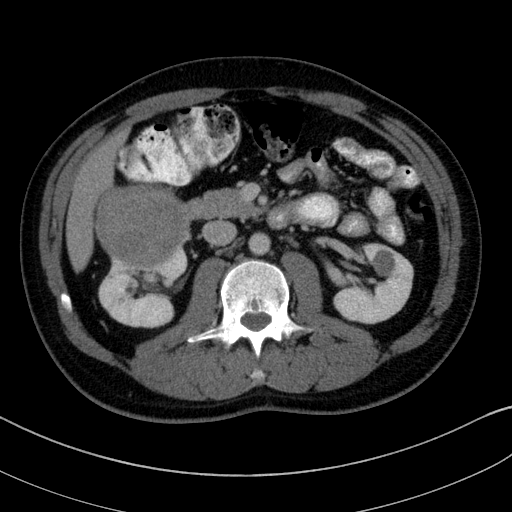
Picture 1: Axial slice of a venous-phase CT, soft-tissue window (W 450, L 110), mean of 3 thin slices.
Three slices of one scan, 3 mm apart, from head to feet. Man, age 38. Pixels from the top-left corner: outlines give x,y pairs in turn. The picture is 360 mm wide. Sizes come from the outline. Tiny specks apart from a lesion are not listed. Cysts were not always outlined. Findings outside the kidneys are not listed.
The right kidney is seen; outline (187,239,182,246,187,257,187,267,179,277,178,289,170,293,174,309,173,319,156,327,133,327,112,319,98,298,99,285,111,266,110,256,127,267,148,269,170,257). A mass in the right kidney is seen (69 mm in long axis, about 85 HU); outline (128,186,170,189,185,207,188,238,169,257,153,267,125,265,106,252,96,233,99,200,107,192). The left kidney is seen (averaging 170 HU); outline (368,243,390,247,410,261,413,269,412,287,402,308,394,315,373,323,344,318,333,302,344,275,349,273,357,276,365,288,371,291,375,283,394,270,394,254,386,249,375,252,371,266,363,251,363,246).
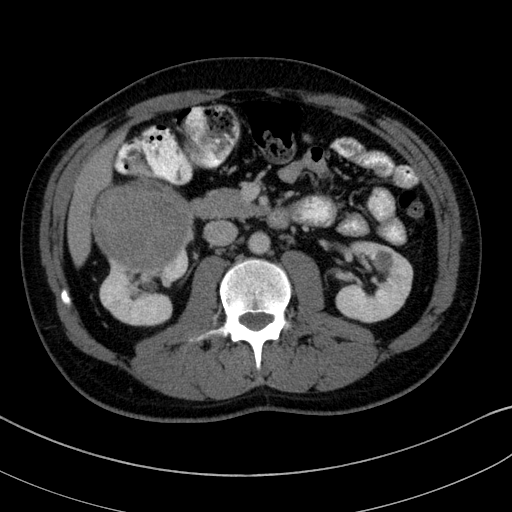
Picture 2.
Mass in the right kidney: 72 × 65 mm, averaging 80 HU; outline (130,182,158,182,171,187,186,200,192,221,191,238,183,244,173,260,159,270,145,271,119,265,102,253,95,239,94,211,97,199,103,191). The picture shows the right kidney, outline (188,241,185,248,188,265,185,274,169,288,161,285,159,279,155,279,158,291,169,296,172,313,169,319,155,325,131,325,115,319,101,305,99,288,110,270,108,258,129,270,154,272,173,260). Left kidney: mean 170 HU; outline (356,242,372,242,388,246,406,258,412,267,411,289,403,304,394,314,378,321,365,322,342,315,336,306,336,294,341,287,348,283,340,279,344,273,353,273,365,291,371,294,376,283,383,279,383,274,388,272,394,265,390,253,378,251,372,261,379,272,368,258,353,253,352,245).
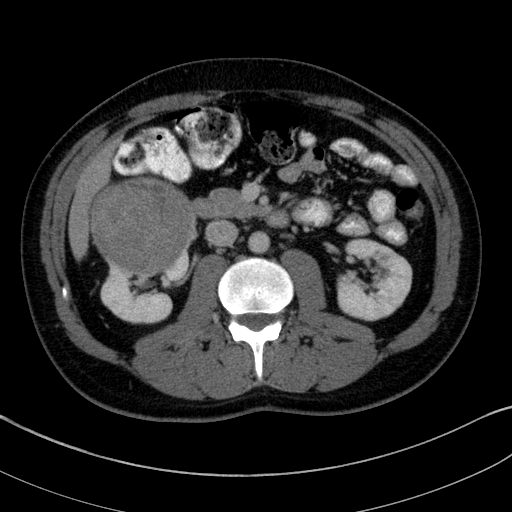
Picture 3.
The picture shows a mass in the right kidney, 76 mm in long axis, averaging 80 HU; outline (132,179,155,179,172,184,187,197,194,215,195,235,172,265,153,274,131,272,119,269,99,253,92,234,91,210,98,192,112,183). Right kidney: outline (189,244,189,266,180,285,163,288,158,276,150,278,156,283,158,290,166,292,171,298,172,308,167,318,154,323,131,323,115,317,101,303,100,288,108,275,107,261,126,272,153,275,172,265). Left kidney: 59 × 59 mm, mean 165 HU; outline (366,239,385,245,410,264,410,290,393,313,374,320,356,318,344,313,338,305,337,280,339,274,349,270,353,271,367,292,373,290,374,278,378,274,372,259,358,258,347,252,346,246,353,240).
Tissue diagnosis of the mass in the right kidney: chromophobe RCC.